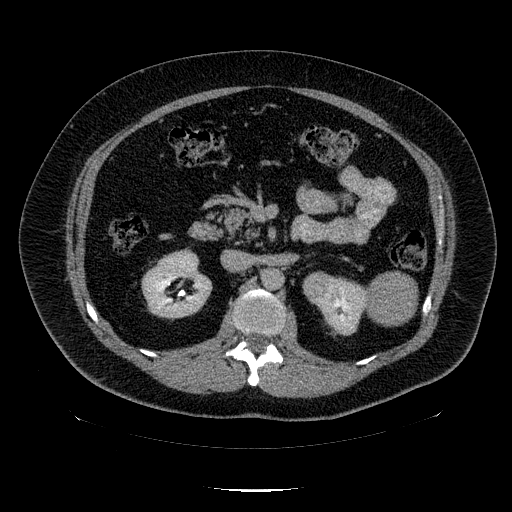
Picture 1: Contrast-enhanced CT, axial slice, soft-tissue window.
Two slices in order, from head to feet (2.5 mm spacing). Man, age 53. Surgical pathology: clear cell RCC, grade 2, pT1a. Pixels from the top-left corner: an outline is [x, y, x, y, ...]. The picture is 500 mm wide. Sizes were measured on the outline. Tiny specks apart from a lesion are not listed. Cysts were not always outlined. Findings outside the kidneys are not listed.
- Right kidney: 74 × 63 mm; outline [178, 250, 190, 250, 196, 254, 198, 270, 211, 282, 209, 296, 200, 310, 189, 316, 169, 319, 154, 315, 147, 308, 141, 289, 142, 278, 164, 255]
- Tumor in the upper pole of the left kidney: 33 mm in long axis; outline [317, 271, 322, 271, 332, 277, 331, 292, 329, 296, 326, 298, 320, 299, 316, 302, 310, 302, 303, 293, 303, 280, 309, 274]
- Left kidney: 60 mm in long axis; outline [333, 277, 354, 281, 365, 287, 367, 301, 355, 332, 346, 336, 333, 331, 313, 303, 329, 296]
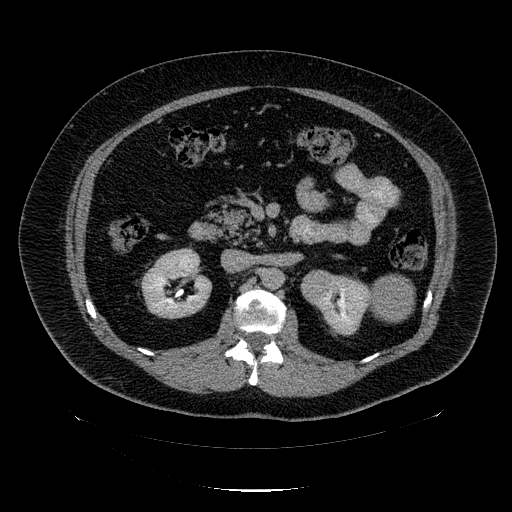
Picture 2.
- Right kidney: 75 × 65 mm; outline [189, 247, 200, 258, 200, 273, 210, 280, 210, 295, 204, 307, 190, 316, 170, 319, 157, 316, 148, 311, 141, 290, 141, 278, 161, 255]
- Tumor in the upper pole of the left kidney: 37 × 32 mm; outline [311, 270, 326, 270, 332, 274, 335, 280, 334, 289, 328, 299, 322, 302, 312, 304, 304, 299, 300, 289, 300, 284, 303, 276]
- Left kidney: 62 mm in long axis; outline [333, 275, 344, 275, 358, 279, 369, 286, 371, 294, 369, 306, 359, 328, 348, 336, 330, 329, 319, 310, 313, 305, 330, 297, 336, 285]